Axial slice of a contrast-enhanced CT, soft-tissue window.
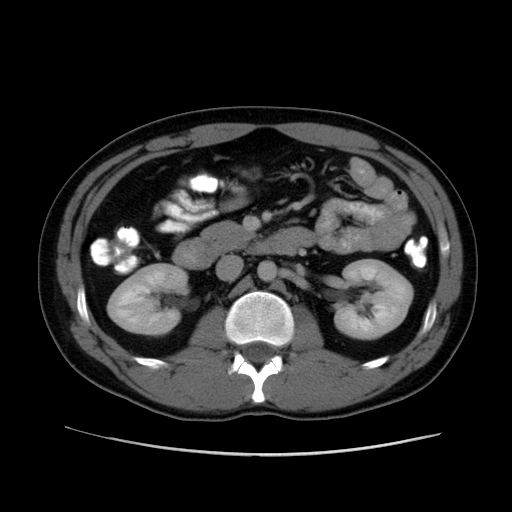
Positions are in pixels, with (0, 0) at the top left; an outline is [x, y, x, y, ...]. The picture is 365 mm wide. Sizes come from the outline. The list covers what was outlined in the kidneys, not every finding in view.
FINDINGS:
1. The right kidney is seen (6.5 × 5.0 cm); outline [167, 263, 186, 270, 189, 287, 180, 320, 173, 330, 161, 337, 149, 337, 127, 331, 109, 319, 106, 305, 118, 285, 144, 266].
2. The left kidney is seen (6.3 × 5.8 cm); outline [362, 259, 380, 260, 397, 269, 411, 283, 413, 290, 411, 303, 403, 321, 373, 340, 350, 338, 339, 332, 333, 322, 335, 313, 332, 305, 335, 302, 331, 298, 342, 270, 346, 264].